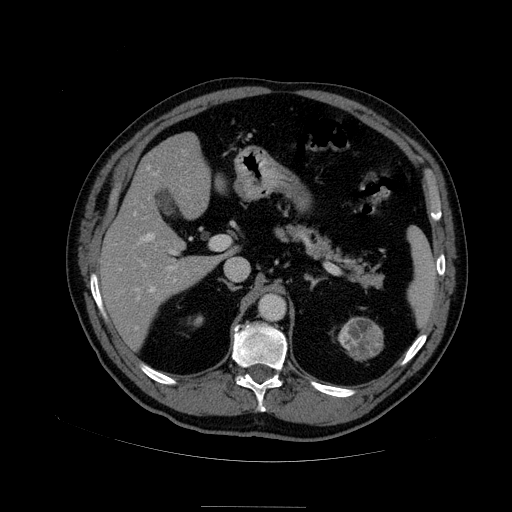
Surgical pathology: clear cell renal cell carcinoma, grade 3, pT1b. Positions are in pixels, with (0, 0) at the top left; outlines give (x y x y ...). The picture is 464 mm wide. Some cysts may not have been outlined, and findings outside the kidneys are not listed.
| Finding | Details | Position |
|---|---|---|
| Right kidney | 17 × 11 mm, averaging 40 HU | outline (199 314 203 315 204 318 203 323 196 327 188 324 187 322 187 319 188 317) |
| Mass in the upper pole of the left kidney | 44 × 41 mm, mean 80 HU | outline (356 316 369 318 382 328 383 335 381 352 361 361 349 357 337 338 341 326 350 318) |
Contrast-enhanced CT, axial slice, soft-tissue window (W 450, L 110).